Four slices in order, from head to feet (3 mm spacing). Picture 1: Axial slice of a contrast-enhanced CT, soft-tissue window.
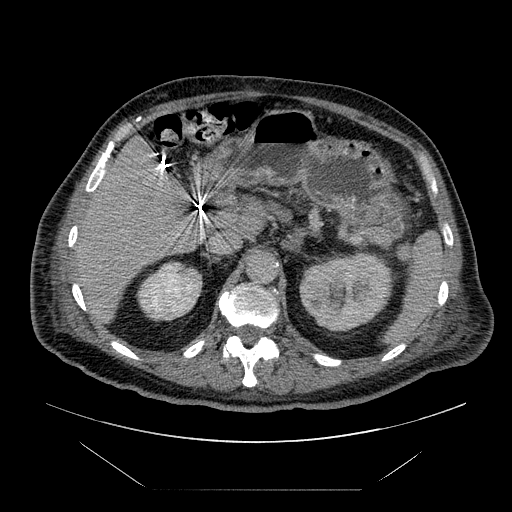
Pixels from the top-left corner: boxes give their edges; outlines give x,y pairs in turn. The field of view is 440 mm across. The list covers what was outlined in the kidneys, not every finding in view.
The right kidney is seen (6.1 cm in long axis); outline (169,261,180,262,201,273,202,291,193,307,183,316,155,321,141,311,136,296,139,286,162,264). The picture shows a cyst in the left kidney (no. 1), 0.8 × 0.5 cm; box (left=311, top=300, right=319, bottom=305). The left kidney is seen (8.2 × 6.3 cm); outline (360,252,378,256,390,268,392,279,391,294,384,309,371,321,348,331,331,331,317,325,306,311,299,293,299,285,306,268,314,264).
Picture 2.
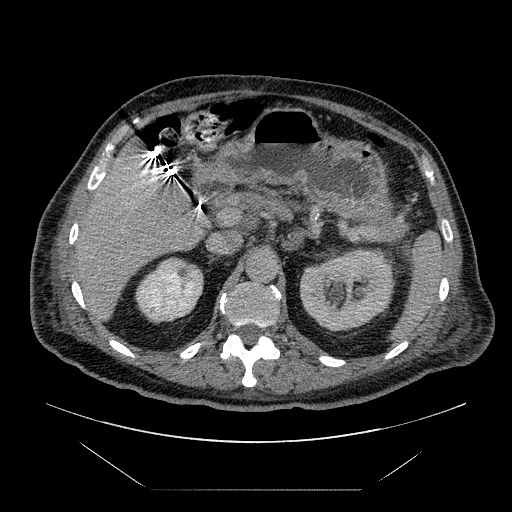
The right kidney is seen (6.5 × 5.0 cm); outline (167,258,179,258,195,264,202,271,202,293,193,309,171,321,155,323,148,321,138,309,134,297,141,280). The left kidney is seen (8.5 × 6.4 cm); outline (356,249,382,251,384,260,391,263,394,280,391,300,385,311,365,324,339,331,331,331,319,325,307,314,299,291,300,279,306,267). Cyst in the left kidney (no. 2): 1.2 cm in long axis; box (left=383, top=251, right=394, bottom=262).
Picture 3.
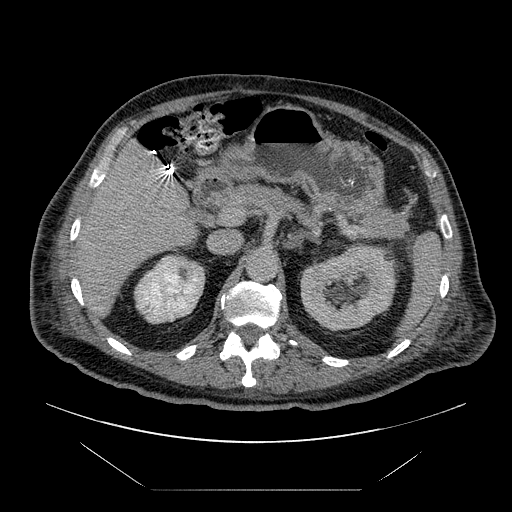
The right kidney is seen (6.9 cm in long axis); outline (177,254,202,264,205,280,202,294,191,313,173,321,152,324,135,309,135,285,161,258). Left kidney: 8.8 cm in long axis; outline (354,244,385,248,382,259,388,263,394,261,396,281,392,303,387,311,375,315,365,325,336,331,319,325,308,315,300,295,300,279,306,267,339,256). The picture shows a cyst in the left kidney (no. 2), 1.2 cm in long axis; outline (386,249,393,251,394,260,388,262,383,259,383,254).
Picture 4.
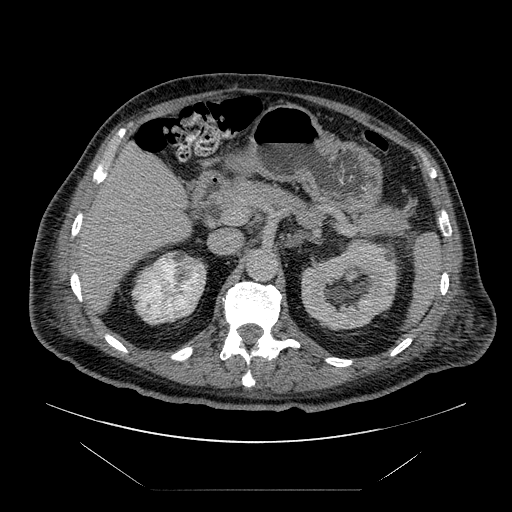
The right kidney is seen (7.3 × 5.5 cm); outline (170,251,178,251,172,257,176,263,184,258,184,253,199,258,205,264,206,278,195,310,188,316,172,322,151,325,136,313,131,295,138,271). Right renal cyst: 1.1 cm in long axis; box (left=173, top=252, right=184, bottom=262). The picture shows the left kidney, 9.0 × 6.9 cm; outline (355,239,366,239,389,249,382,257,388,262,395,258,397,281,394,299,388,310,375,315,366,325,338,330,320,325,318,320,309,316,301,297,301,276,306,267,339,255). A cyst in the left kidney (no. 2) is seen (1.1 cm in long axis); box (left=383, top=250, right=394, bottom=261).